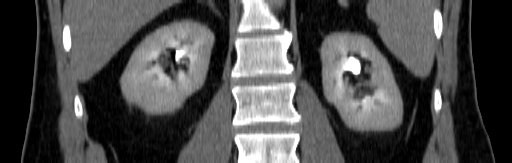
Delayed-phase CT, coronal reformat, soft-tissue window (W 450, L 110).
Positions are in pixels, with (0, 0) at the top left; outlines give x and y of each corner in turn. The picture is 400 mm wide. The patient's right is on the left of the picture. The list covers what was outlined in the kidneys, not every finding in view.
- Right kidney: 87 mm in long axis, averaging 135 HU; <outline>177 19 192 19 204 23 213 33 214 40 201 88 185 99 181 107 172 114 146 114 135 105 128 104 122 95 119 81 139 42 159 26</outline>
- Left kidney: 91 × 57 mm; <outline>331 32 359 32 371 38 388 61 402 99 402 117 398 126 392 130 362 132 346 126 324 94 320 49 325 35</outline>